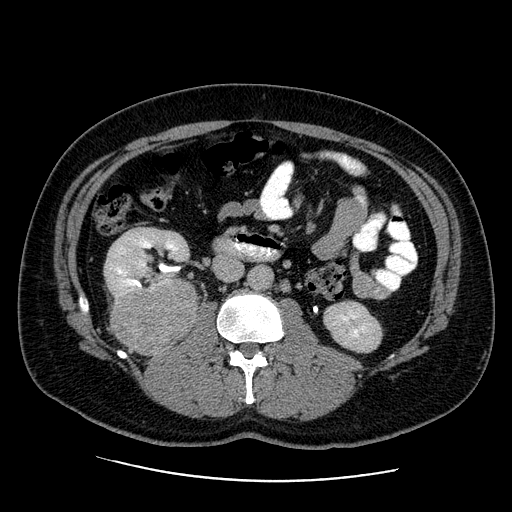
Axial slice of a delayed-phase CT, soft-tissue window (W 360, L 60).
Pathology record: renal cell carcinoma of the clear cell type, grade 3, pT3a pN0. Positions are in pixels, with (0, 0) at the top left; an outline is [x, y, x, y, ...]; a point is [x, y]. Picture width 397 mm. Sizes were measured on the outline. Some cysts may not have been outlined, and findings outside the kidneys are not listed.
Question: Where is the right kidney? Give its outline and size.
Answer: Outline [153, 226, 172, 230, 183, 236, 190, 248, 191, 263, 183, 267, 179, 276, 184, 279, 190, 273, 190, 281, 171, 278, 149, 286, 136, 286, 117, 295, 113, 300, 104, 281, 104, 261, 111, 243, 132, 227], 7.4 × 5.9 cm.
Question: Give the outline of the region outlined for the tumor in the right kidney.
Answer: Outline [170, 279, 191, 282, 198, 298, 195, 320, 190, 332, 175, 343, 148, 356, 130, 350, 109, 332, 110, 308, 118, 295, 132, 288, 149, 287].
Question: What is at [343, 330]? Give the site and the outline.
Answer: Left kidney, 5.0 cm in long axis; outline [345, 301, 353, 301, 366, 307, 381, 328, 382, 335, 377, 346, 369, 352, 357, 352, 341, 346, 324, 324, 323, 316, 327, 307].